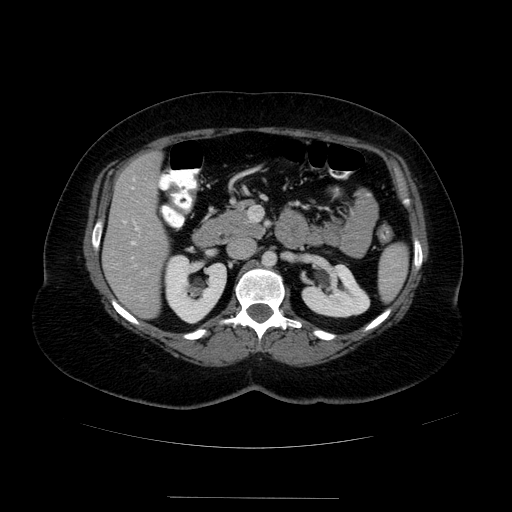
Picture 1: Contrast-enhanced CT, axial slice, soft-tissue window.
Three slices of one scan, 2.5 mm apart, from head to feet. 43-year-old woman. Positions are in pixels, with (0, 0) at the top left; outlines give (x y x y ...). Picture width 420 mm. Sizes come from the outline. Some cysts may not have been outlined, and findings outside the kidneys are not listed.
Right kidney: 5.9 × 5.3 cm; outline (174 255 184 255 190 261 206 267 219 262 226 268 225 286 218 301 208 314 195 323 180 319 166 299 166 263). The picture shows the left kidney, 5.7 cm in long axis; outline (341 264 346 266 358 285 368 295 369 304 364 312 344 317 319 314 305 304 302 291 309 282 316 282 317 276 325 276 329 267).
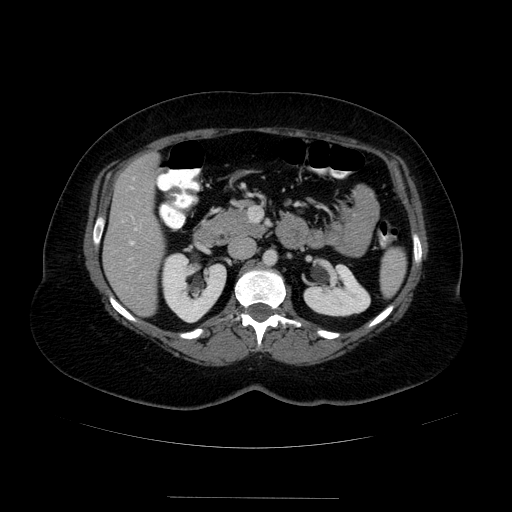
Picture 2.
Right kidney: 6.0 cm in long axis; outline (172 253 182 253 190 261 200 265 197 272 187 278 189 284 196 275 202 278 204 269 210 264 222 264 226 270 226 280 217 300 194 322 181 319 166 304 161 276 166 257). The picture shows the left kidney, 5.5 × 4.3 cm; outline (337 264 342 264 367 290 370 302 367 309 358 313 321 314 305 303 305 289 317 279 325 277).
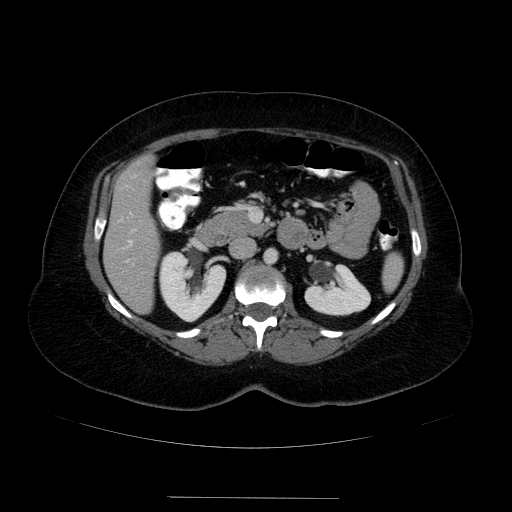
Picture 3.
The right kidney is seen (6.1 cm in long axis); outline (178 251 186 256 195 269 192 280 202 276 206 267 221 265 225 269 225 280 218 296 194 321 185 321 174 314 160 293 160 264 168 252). The left kidney is seen (5.5 × 4.2 cm); outline (341 264 367 288 370 301 365 309 357 312 324 314 306 303 305 290 315 278).